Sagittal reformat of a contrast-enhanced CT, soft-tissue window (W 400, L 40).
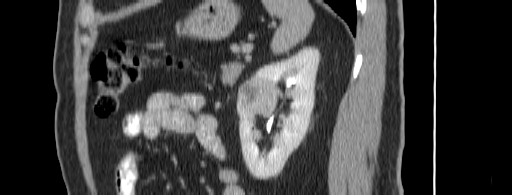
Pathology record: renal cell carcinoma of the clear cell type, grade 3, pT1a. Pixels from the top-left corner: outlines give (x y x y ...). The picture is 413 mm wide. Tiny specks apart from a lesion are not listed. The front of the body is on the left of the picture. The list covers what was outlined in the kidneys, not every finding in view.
- Tumor in the left kidney: 37 × 33 mm, averaging 95 HU; outline (254 75 266 77 274 81 280 90 279 98 271 113 248 114 240 110 238 107 237 97 239 87)
- Left kidney: about 150 HU; outline (304 46 314 46 319 50 320 60 309 129 278 175 271 179 254 178 245 166 237 106 245 113 256 115 255 125 262 137 257 143 260 150 270 147 272 133 266 131 264 125 267 118 261 115 271 114 276 106 279 107 284 101 280 96 281 90 285 91 285 84 277 85 266 77 257 76 256 72 263 65 285 58)